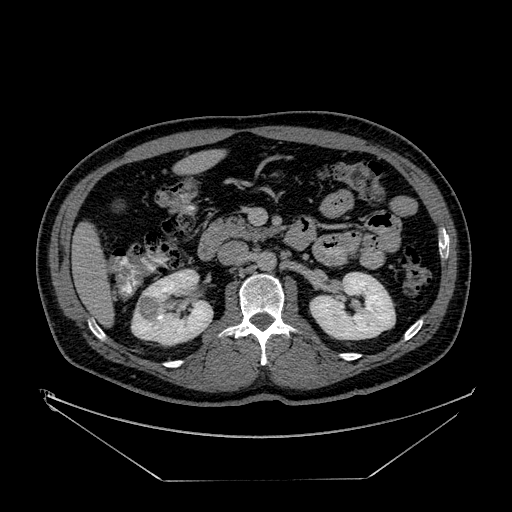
Picture 1: Contrast-enhanced CT, axial slice, soft-tissue window (W 400, L 90).
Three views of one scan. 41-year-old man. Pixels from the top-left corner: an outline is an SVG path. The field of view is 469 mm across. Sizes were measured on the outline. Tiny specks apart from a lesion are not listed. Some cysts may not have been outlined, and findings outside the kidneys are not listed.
- Region outlined for the tumor in the middle part of the right kidney: outline M141 296H155L159 298L160 301V310L159 314L155 320L152 321H148L144 319L138 312L137 305L139 298Z
- Right kidney: 82 × 65 mm; outline M195 269L204 289V299L209 302L213 311L212 319L205 330L188 341L173 345H161L134 336L130 327L136 305L140 316L148 322L155 320L161 310L159 298L154 295L139 297L142 291L159 278L176 271Z
- Left kidney: 81 mm in long axis; outline M350 272L369 274L386 288L393 302V327L377 336L359 340H340L328 335L310 313V301L326 292L324 291Z
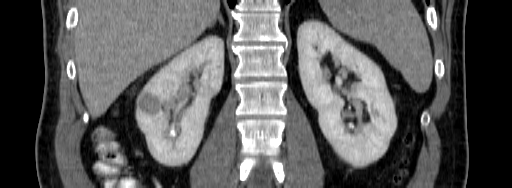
Picture 2: Coronal reformat of a contrast-enhanced CT, soft-tissue window (W 400, L 90).
- Region outlined for the tumor in the middle part of the right kidney: outline M142 93H153L159 96L160 107L157 113H144L137 105L138 96Z
- Right kidney: 130 × 68 mm; outline M207 35H217L223 41V80L219 91L210 101L201 140L194 154L184 165H162L147 148L145 136L138 127L135 115L136 101L138 108L144 113L156 114L161 108V98L154 92L139 93L150 76L175 55Z
- Left kidney: 146 × 74 mm; outline M306 19L325 22L377 63L394 101L397 123L387 149L375 162L362 168L349 165L334 152L319 127L317 112L304 92L298 70L296 36L299 25Z
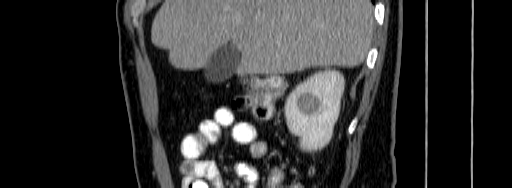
Picture 3: Sagittal reformat of a contrast-enhanced CT, soft-tissue window (W 400, L 90).
- Region outlined for the tumor in the middle part of the right kidney: outline M300 93H313L321 100V104L318 111L313 113H301L296 108V98Z
- Right kidney: 82 mm in long axis, averaging 165 HU; outline M335 68L345 80L340 111L328 143L322 149L307 152L300 148L297 136L287 127L284 107L287 96L296 85L315 71Z
Tissue diagnosis of the tumor in the middle part of the right kidney: clear cell renal cell carcinoma.